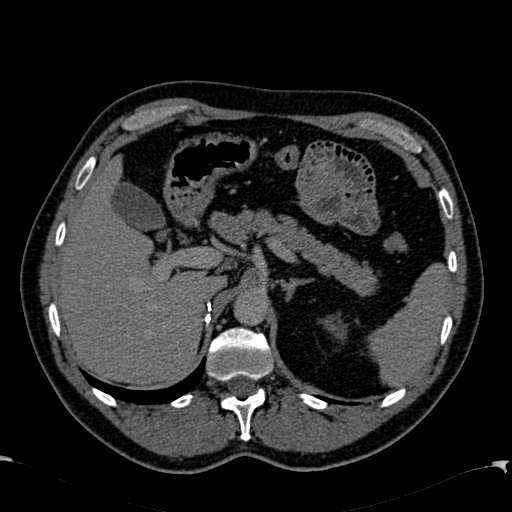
Contrast-enhanced CT (delayed phase), axial slice, soft-tissue window, mean of 3 thin slices.
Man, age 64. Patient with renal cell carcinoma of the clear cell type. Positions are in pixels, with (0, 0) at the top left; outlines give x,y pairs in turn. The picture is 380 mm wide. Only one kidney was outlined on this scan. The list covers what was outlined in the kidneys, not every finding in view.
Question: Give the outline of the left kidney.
Answer: Outline (338,314,339,318,346,325,346,337,343,340,335,337,324,327,321,322,321,319,329,315).